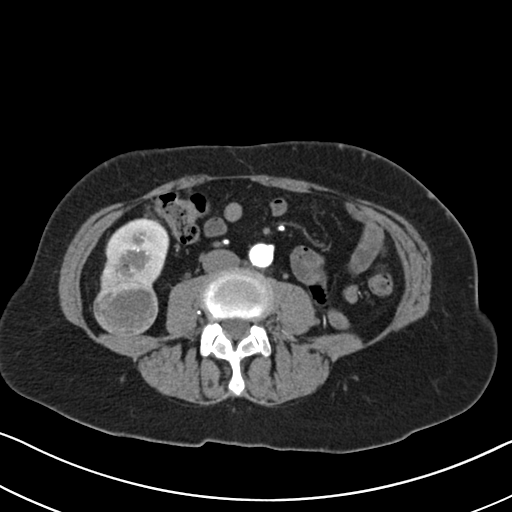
Picture 1: Arterial-phase CT, axial slice, soft-tissue window (W 400, L 40).
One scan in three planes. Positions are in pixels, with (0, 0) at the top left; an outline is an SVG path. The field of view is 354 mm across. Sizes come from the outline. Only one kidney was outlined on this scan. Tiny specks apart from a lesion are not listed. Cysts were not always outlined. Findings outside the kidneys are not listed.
- Mass in the right kidney: 45 × 40 mm, about 50 HU; outline M118 280H134L152 287L157 311L150 328L130 336H119L104 330L96 320L93 310L94 300L103 285Z
- Right kidney: 61 × 43 mm; outline M139 218L162 223L168 235V247L162 270L152 287L135 279H118L101 287L105 247L112 233L124 223Z
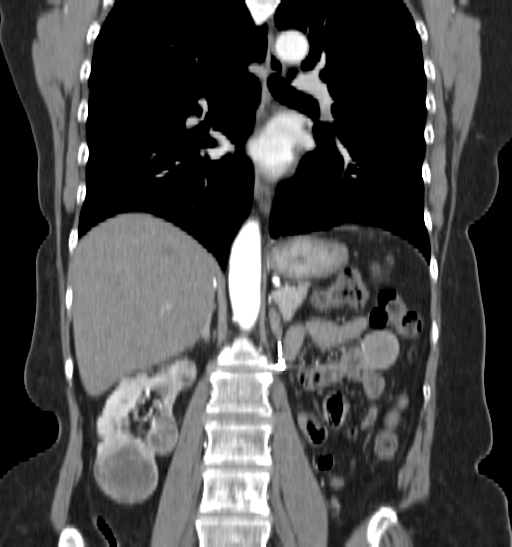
Picture 2: Arterial-phase CT, coronal reformat, soft-tissue window (W 400, L 40).
- Mass in the right kidney: 71 × 45 mm, about 45 HU; outline M159 418H173L176 423L177 441L168 454L155 457L157 480L152 493L137 503H120L104 493L94 477L96 457L108 448L123 443L145 446L149 431Z
- Right kidney: outline M162 370L163 376L179 392L171 409L174 419L172 416L161 417L151 428L149 422L135 420L130 414L131 432H138L140 427L144 433L148 431L145 445L124 442L96 454V444L100 440L95 429V421L107 395L122 378H129L136 373H155Z
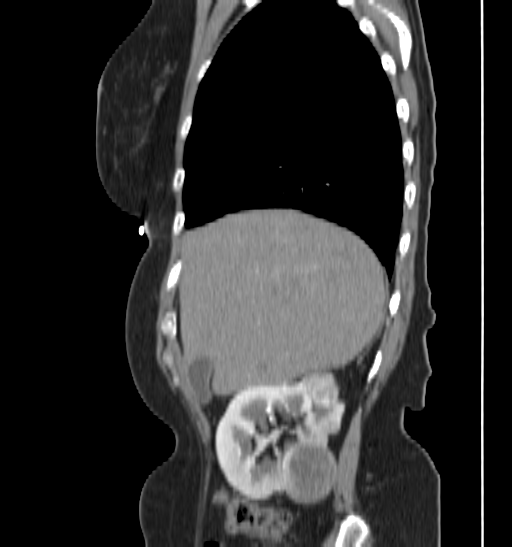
Picture 3: Arterial-phase CT, sagittal reformat, soft-tissue window (W 400, L 40).
- Right kidney: outline M327 370L333 375L334 381L327 377L313 378L306 383L305 392L318 408H330L338 400H342L344 410L340 429L329 435L325 446L318 442H297L288 448L278 473L280 488L278 493L266 498H248L239 493L224 475L218 463L215 445L218 422L230 399L248 386H280L285 382L297 381L309 373Z
- Mass in the right kidney: 44 mm in long axis, about 45 HU; outline M297 443H319L332 452L335 460L336 477L331 490L314 503L295 502L280 485L279 474L283 457L288 448Z
Over the whole scan the mass in the right kidney measures 49 × 40 × 63 mm (long axis, short axis, height), about 49 mL.
Tissue diagnosis of the mass in the right kidney: chromophobe RCC.